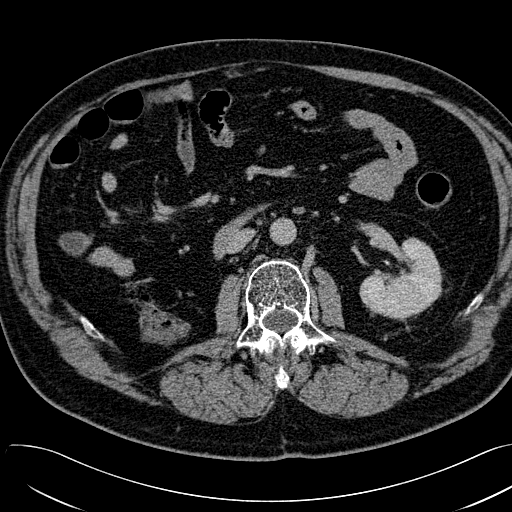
Picture 1: Contrast-enhanced CT (delayed phase), axial slice, soft-tissue window.
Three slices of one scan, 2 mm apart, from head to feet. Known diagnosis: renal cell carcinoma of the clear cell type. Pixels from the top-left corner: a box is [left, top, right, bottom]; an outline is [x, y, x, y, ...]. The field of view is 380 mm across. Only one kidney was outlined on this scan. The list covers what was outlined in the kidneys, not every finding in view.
Left kidney (part 1 of 2): 7 × 4 mm; box [383, 259, 390, 265]. The left kidney (part 2 of 2) is seen (65 mm in long axis); outline [409, 237, 421, 240, 433, 251, 440, 267, 442, 278, 439, 297, 424, 310, 403, 319, 371, 311, 360, 296, 360, 286, 364, 278, 375, 269, 392, 275, 398, 274, 400, 268, 409, 269, 406, 263, 398, 263, 394, 256, 384, 250, 384, 247, 392, 240, 399, 246].
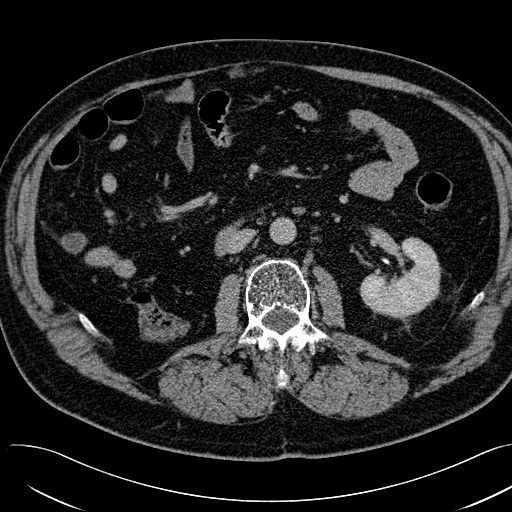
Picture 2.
The left kidney (part 1 of 2) is seen (8 mm in long axis); box [381, 258, 389, 265]. Left kidney (part 2 of 2): 65 mm in long axis; outline [408, 237, 419, 238, 432, 248, 441, 271, 439, 295, 423, 309, 404, 318, 372, 311, 360, 294, 363, 280, 378, 268, 389, 277, 401, 274, 397, 260, 383, 247, 391, 240, 400, 246].
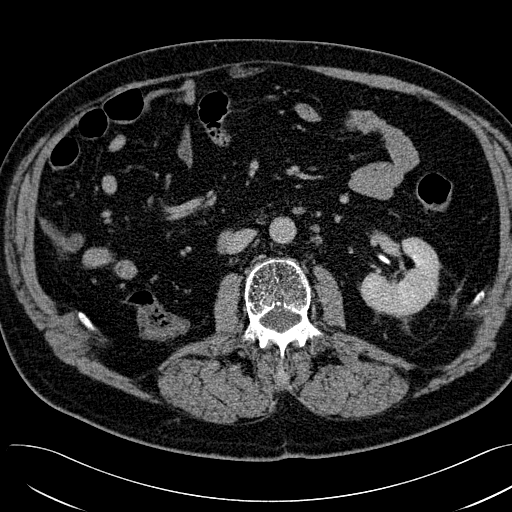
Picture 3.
The left kidney is seen (65 × 56 mm); outline [411, 236, 420, 238, 435, 251, 440, 263, 435, 297, 407, 316, 398, 317, 376, 312, 366, 303, 360, 287, 365, 276, 375, 270, 371, 265, 379, 267, 387, 279, 398, 269, 396, 258, 384, 254, 390, 261, 388, 265, 378, 258, 378, 254, 383, 253, 382, 245, 388, 239, 399, 244, 402, 239].